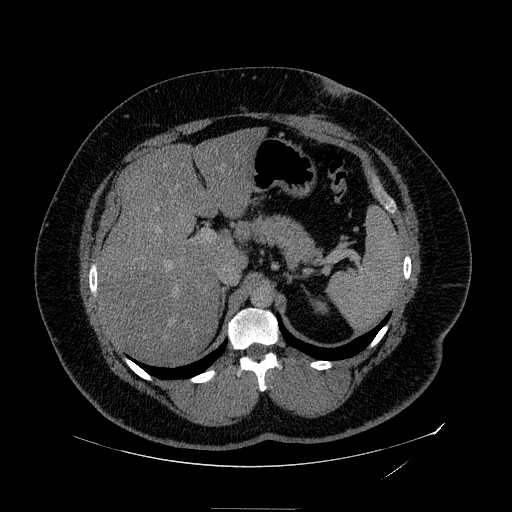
Axial slice of a contrast-enhanced CT, soft-tissue window (W 400, L 90).
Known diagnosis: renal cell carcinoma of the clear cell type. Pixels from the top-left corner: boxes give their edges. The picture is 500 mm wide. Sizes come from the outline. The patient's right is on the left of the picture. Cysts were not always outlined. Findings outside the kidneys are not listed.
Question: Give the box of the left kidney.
Answer: Box (left=310, top=299, right=329, bottom=313), 21 × 13 mm.